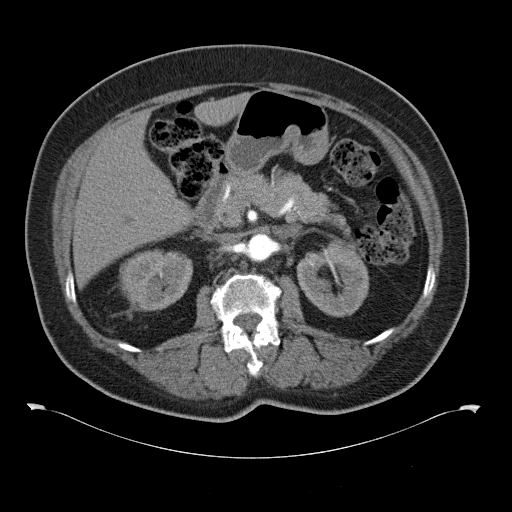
Contrast-enhanced CT, axial slice, soft-tissue window (W 400, L 40).
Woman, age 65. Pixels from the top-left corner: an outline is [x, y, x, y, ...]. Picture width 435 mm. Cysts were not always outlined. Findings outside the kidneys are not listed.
| Finding | Details | Position |
|---|---|---|
| Right kidney | 6.5 cm in long axis | outline [155, 249, 185, 254, 191, 260, 191, 278, 184, 293, 176, 302, 161, 309, 142, 310, 125, 297, 119, 276, 121, 265, 136, 253] |
| Left kidney | 6.7 × 6.0 cm | outline [333, 239, 340, 239, 353, 247, 363, 261, 368, 276, 367, 293, 355, 312, 343, 316, 323, 312, 313, 304, 301, 289, 297, 274, 298, 263, 306, 253, 319, 251] |